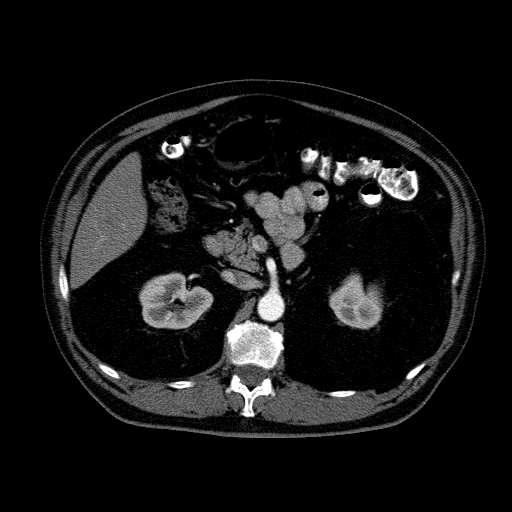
Picture 1: Axial slice of a contrast-enhanced CT, soft-tissue window (W 400, L 90).
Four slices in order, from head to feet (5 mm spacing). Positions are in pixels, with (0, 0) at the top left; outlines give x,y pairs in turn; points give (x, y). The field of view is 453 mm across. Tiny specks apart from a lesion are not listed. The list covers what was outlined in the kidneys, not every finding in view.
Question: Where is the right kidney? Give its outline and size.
Answer: Outline (175,272,185,275,187,287,202,287,212,295,213,300,209,308,189,326,178,329,155,327,147,324,142,317,139,292,146,281,158,275), 6.7 cm in long axis.
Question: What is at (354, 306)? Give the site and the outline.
Answer: Left kidney, 5.1 × 4.7 cm, about 105 HU; outline (354,273,360,275,364,290,373,284,379,287,383,305,380,319,377,324,365,329,342,323,329,303,331,292,340,286,348,275).
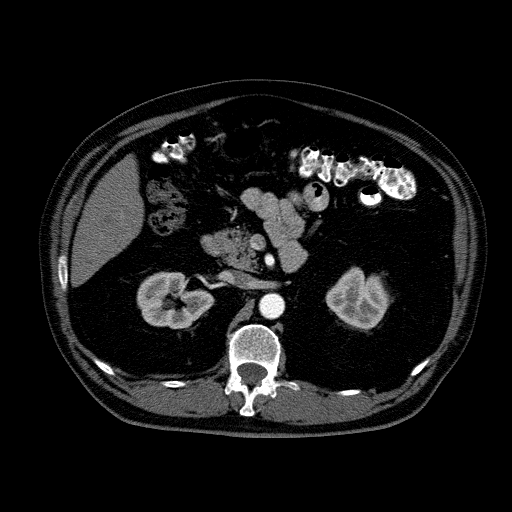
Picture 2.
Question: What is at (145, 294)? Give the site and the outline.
Answer: Right kidney, 6.9 × 5.1 cm; outline (162,271,180,272,188,280,187,290,202,289,213,296,213,303,187,327,175,329,149,324,143,319,137,304,137,292,142,281).
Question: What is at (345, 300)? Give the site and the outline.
Answer: Left kidney, 5.7 × 5.3 cm, about 105 HU; outline (353,267,362,270,366,278,370,275,379,275,389,297,388,305,381,319,369,329,355,327,340,319,327,305,325,299,331,287,336,284,342,275).
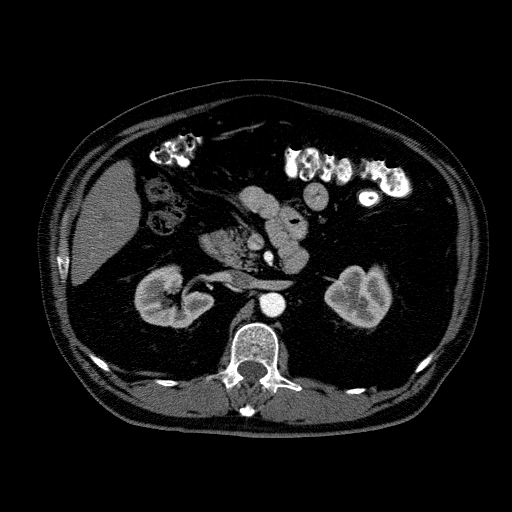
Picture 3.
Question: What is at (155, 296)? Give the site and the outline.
Answer: Right kidney, 7.1 × 5.5 cm; outline (173,264,180,269,182,280,180,290,174,293,163,292,164,297,170,300,169,306,175,305,180,308,181,292,190,282,188,291,207,293,213,298,213,305,184,327,152,324,142,319,135,306,135,292,139,281,153,270).
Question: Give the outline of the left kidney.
Answer: Outline (354,265,366,272,377,265,383,271,391,291,391,302,386,314,378,324,368,328,354,325,343,319,325,301,325,292,328,287,337,280,342,270), 6.0 × 5.6 cm.
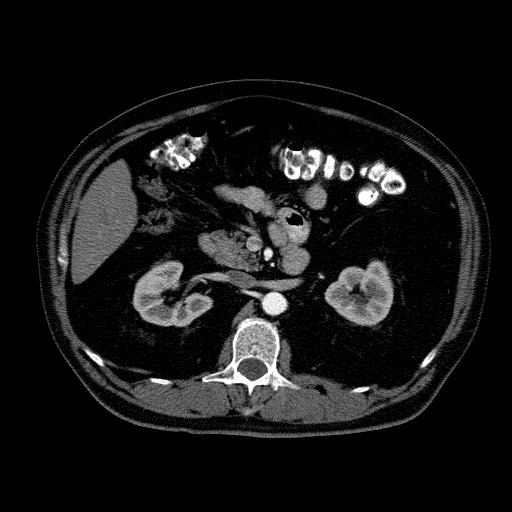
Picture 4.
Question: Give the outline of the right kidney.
Answer: Outline (177,261,183,267,180,286,161,293,164,304,170,307,196,292,212,299,211,308,183,326,155,324,142,319,133,305,133,295,137,281,154,265).
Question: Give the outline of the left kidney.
Answer: Outline (372,260,379,260,386,264,391,279,391,306,386,316,377,323,356,324,338,313,325,301,326,289,337,280,342,270,353,266,364,270), 6.3 cm in long axis.